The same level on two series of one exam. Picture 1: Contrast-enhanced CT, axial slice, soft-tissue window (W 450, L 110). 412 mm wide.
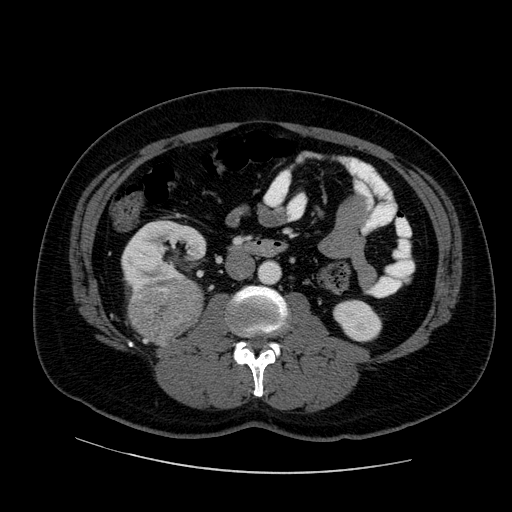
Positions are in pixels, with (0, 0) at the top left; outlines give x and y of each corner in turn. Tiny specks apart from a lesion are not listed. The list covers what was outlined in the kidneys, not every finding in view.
Right kidney: 7.6 cm in long axis; <outline>156 220 169 220 198 230 206 242 206 251 198 266 190 270 189 275 192 280 176 277 150 283 131 295 131 287 123 277 120 258 128 240 140 227</outline>. The region outlined for the mass in the right kidney is seen; <outline>175 278 196 282 203 292 203 305 198 322 165 345 158 345 131 328 127 308 131 296 141 288</outline>. Left kidney: 4.2 × 3.0 cm, averaging 195 HU; <outline>348 300 359 300 368 305 376 313 381 323 377 336 371 340 359 341 347 335 333 315 336 304</outline>.
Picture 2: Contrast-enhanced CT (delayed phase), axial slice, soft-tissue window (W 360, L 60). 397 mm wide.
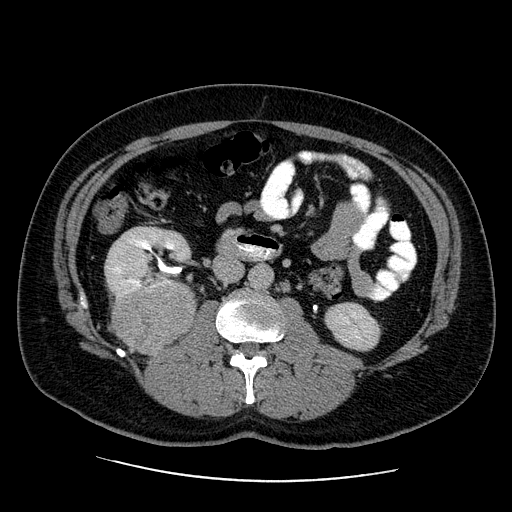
Right kidney: 7.3 × 5.3 cm; <outline>154 225 174 230 182 234 191 249 191 264 183 269 179 276 180 280 187 283 163 280 147 286 134 287 114 298 108 291 104 278 106 254 112 242 133 226</outline>. The region outlined for the mass in the right kidney is seen; <outline>164 281 178 281 191 286 196 301 191 327 157 353 148 355 131 350 109 329 111 308 120 295 134 288</outline>. Left kidney: 4.7 cm in long axis, about 125 HU; <outline>341 303 354 303 363 306 379 326 380 335 376 345 369 350 362 351 341 344 325 323 325 313 328 308</outline>.
Pathology of the mass in the right kidney: clear cell RCC.